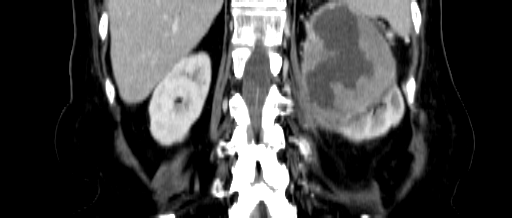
TECHNIQUE: Coronal reformat of a contrast-enhanced CT, soft-tissue window (W 300, L 70).
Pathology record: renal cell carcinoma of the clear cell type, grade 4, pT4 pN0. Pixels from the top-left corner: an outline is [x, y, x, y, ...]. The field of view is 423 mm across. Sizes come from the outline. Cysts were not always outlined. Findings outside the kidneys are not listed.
FINDINGS:
1. The right kidney is seen (8.6 cm in long axis, averaging 155 HU); outline [197, 51, 204, 51, 211, 61, 211, 80, 200, 114, 182, 141, 175, 144, 160, 144, 150, 132, 148, 107, 154, 88, 181, 58].
2. Region outlined for the mass in the left kidney: outline [329, 3, 343, 3, 355, 12, 373, 18, 380, 28, 396, 62, 396, 85, 382, 102, 351, 118, 338, 132, 330, 132, 317, 126, 301, 110, 298, 98, 300, 89, 298, 80, 301, 74, 301, 43, 306, 38, 305, 22, 319, 6].
3. The picture shows the left kidney, outline [396, 88, 400, 91, 405, 106, 403, 117, 384, 135, 368, 141, 351, 141, 341, 134, 342, 128, 352, 118, 382, 102].